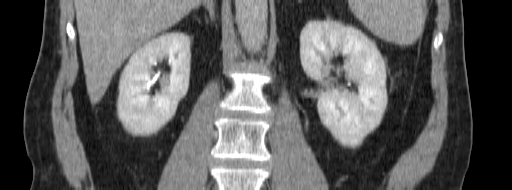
Contrast-enhanced CT (delayed phase), coronal reformat, soft-tissue window.
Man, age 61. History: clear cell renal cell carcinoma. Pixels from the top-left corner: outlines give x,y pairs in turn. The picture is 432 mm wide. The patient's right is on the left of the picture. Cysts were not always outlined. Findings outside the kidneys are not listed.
[{"finding": "right kidney", "details": "98 mm in long axis", "outline": "(162,33,186,33,191,40,186,94,178,103,171,120,154,135,131,135,124,129,116,114,118,84,124,66,134,51)"}, {"finding": "left kidney", "details": "115 × 66 mm", "outline": "(329,18,351,24,375,42,386,62,387,106,378,127,368,134,359,147,342,147,319,118,315,93,317,83,305,73,300,60,300,34,302,27,309,21)"}]